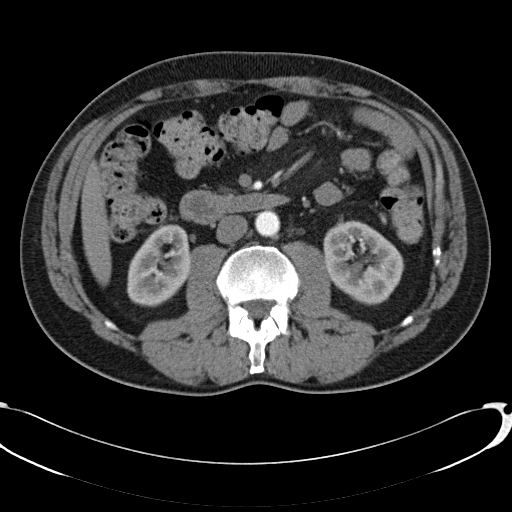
Picture 1: Axial slice of a contrast-enhanced CT (arterial phase), soft-tissue window (W 400, L 50).
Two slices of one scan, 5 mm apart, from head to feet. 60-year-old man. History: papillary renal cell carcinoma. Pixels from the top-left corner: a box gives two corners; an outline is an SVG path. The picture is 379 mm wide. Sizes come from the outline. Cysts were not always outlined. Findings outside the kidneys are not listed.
- Right kidney: 66 mm in long axis, about 80 HU; outline M165 225H177L184 229L187 236L189 271L184 282L173 296L157 305H142L134 302L127 290L128 273L133 257L154 230Z
- Left kidney: 68 mm in long axis, averaging 80 HU; outline M358 221L382 235L399 252L403 265L398 283L383 301L374 304L360 302L338 289L330 279L325 264L323 241L327 231L337 223Z
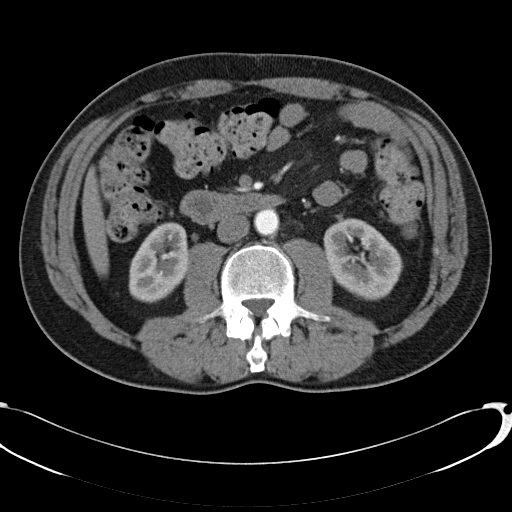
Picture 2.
- Right kidney: 64 mm in long axis, mean 80 HU; outline M172 222L180 225L184 229L187 247V265L183 278L167 296L156 301L149 302L135 298L129 288L130 267L142 242L150 231L163 223Z
- Left kidney (part 1 of 2): 4 × 3 mm; box x1=354 y1=246 x2=358 y2=249
- Left kidney (part 2 of 2): 66 × 50 mm; outline M349 218L362 220L378 230L397 250L401 268L396 283L385 296L365 299L336 283L329 269L323 242L325 231L333 223Z